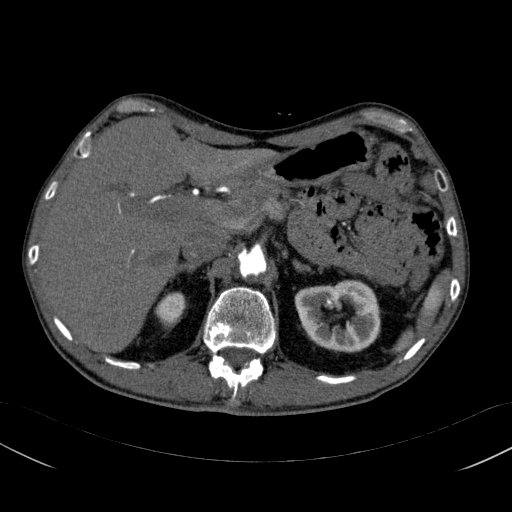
Picture 1: Arterial-phase CT, axial slice, soft-tissue window (W 450, L 110), mean of 3 thin slices.
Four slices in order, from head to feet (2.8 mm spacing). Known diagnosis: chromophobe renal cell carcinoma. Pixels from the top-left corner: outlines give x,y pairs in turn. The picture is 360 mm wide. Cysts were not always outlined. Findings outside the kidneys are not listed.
Right kidney: 2.5 × 1.8 cm, mean 160 HU; outline (174,292,179,292,182,294,183,299,185,300,185,307,184,308,180,316,177,321,171,324,167,325,164,324,160,321,156,314,157,306,164,296,167,294). Left kidney: 6.6 × 5.3 cm; outline (344,280,361,282,372,290,377,300,379,333,361,350,348,352,322,347,306,333,295,307,295,293,309,287,334,286).
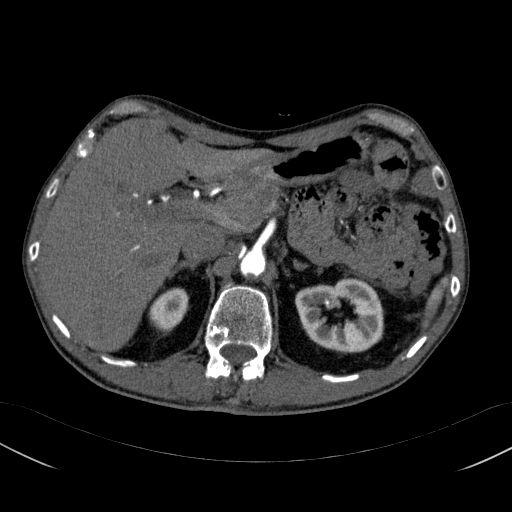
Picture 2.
The picture shows the right kidney, 3.3 × 2.4 cm, about 145 HU; outline (174,288,182,289,188,296,185,314,170,330,158,329,150,320,149,311,150,305,158,295). Left kidney: 6.8 × 5.4 cm; outline (345,278,362,280,373,288,381,304,381,338,367,349,355,352,342,352,319,345,309,338,302,325,295,304,296,293,319,285,334,286).
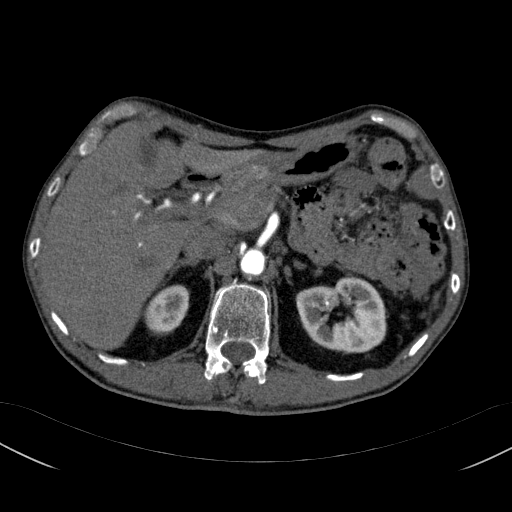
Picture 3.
Right kidney: 4.0 × 2.7 cm, mean 135 HU; outline (179,285,185,287,189,296,188,307,180,324,169,332,156,333,149,331,144,315,150,300,166,287). Left kidney: 6.9 × 5.5 cm; outline (343,277,361,278,380,295,385,309,385,335,378,345,362,352,344,352,323,347,305,330,296,307,296,295,312,287,333,286).
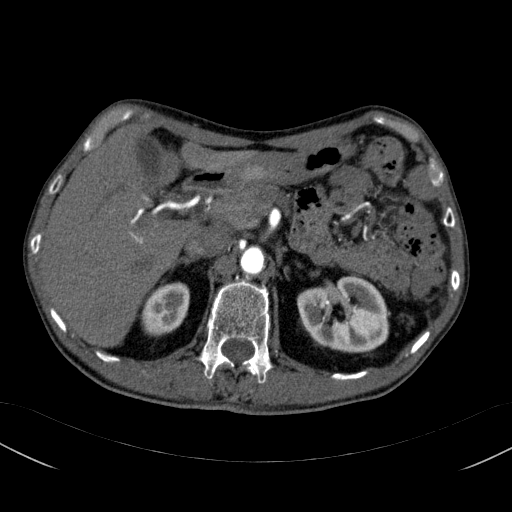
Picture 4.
The picture shows the right kidney, 4.4 cm in long axis; outline (180,283,186,285,189,290,187,313,180,324,172,331,158,335,146,333,141,315,148,295,166,284). Left kidney: 6.9 × 5.5 cm; outline (345,276,365,279,379,290,385,303,388,323,387,337,381,345,364,352,348,352,320,345,311,337,302,323,296,302,299,293,311,288,335,286,338,279).